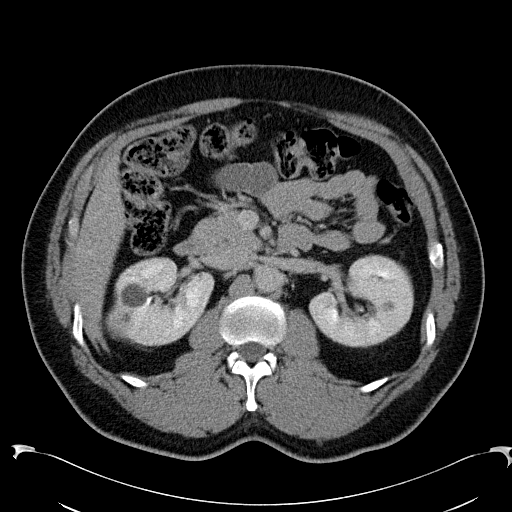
Picture 1: Contrast-enhanced CT, axial slice, soft-tissue window.
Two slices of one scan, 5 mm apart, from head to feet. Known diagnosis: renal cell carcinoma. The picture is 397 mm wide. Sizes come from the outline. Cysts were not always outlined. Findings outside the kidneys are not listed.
A right renal mass is seen (48 × 23 mm). The right kidney is seen (83 × 69 mm). The picture shows the left kidney, 84 mm in long axis.
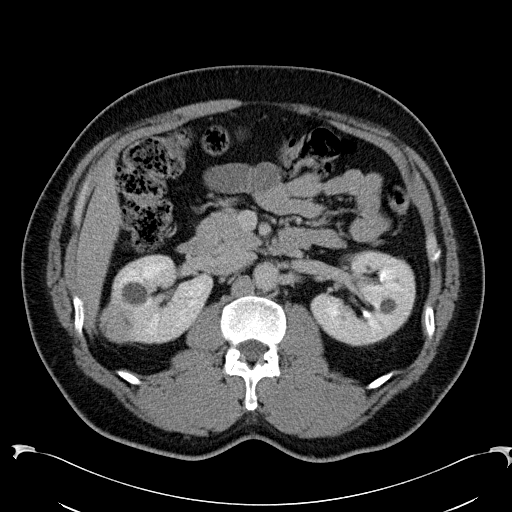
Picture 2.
The picture shows a right renal mass, 51 × 32 mm. The picture shows the right kidney. The picture shows the left kidney, 85 × 71 mm.